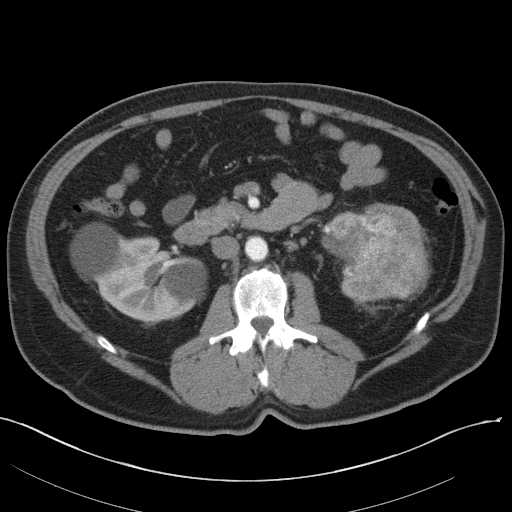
Picture 1: Axial slice of a contrast-enhanced CT, soft-tissue window.
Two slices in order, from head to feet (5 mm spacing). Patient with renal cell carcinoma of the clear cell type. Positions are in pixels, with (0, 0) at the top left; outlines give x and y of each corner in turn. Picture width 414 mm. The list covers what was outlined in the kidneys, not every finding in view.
Cyst in the middle part of the right kidney (no. 1): 4.8 × 4.5 cm; <outline>94 223 104 224 120 236 123 263 121 268 107 275 85 280 71 260 71 243 84 226</outline>. The picture shows the right kidney, <outline>121 237 155 237 159 241 160 249 170 251 173 258 186 258 165 270 161 285 180 303 196 302 185 313 155 323 145 322 122 313 103 300 94 280 121 268 124 252</outline>. Cyst in the middle part of the right kidney (no. 2): 3.8 × 3.6 cm; <outline>188 258 198 260 203 264 206 273 204 294 200 300 180 302 163 287 161 283 162 276 165 270 175 263</outline>. Left kidney: <outline>343 270 363 286 368 294 382 299 359 303 344 295 340 286</outline>. Mass in the left kidney: 9.4 × 7.3 cm; <outline>375 203 402 207 412 212 421 228 423 246 428 254 429 272 425 287 403 299 383 298 369 294 343 270 343 260 331 245 327 224 335 215 343 212 362 213 366 207</outline>.
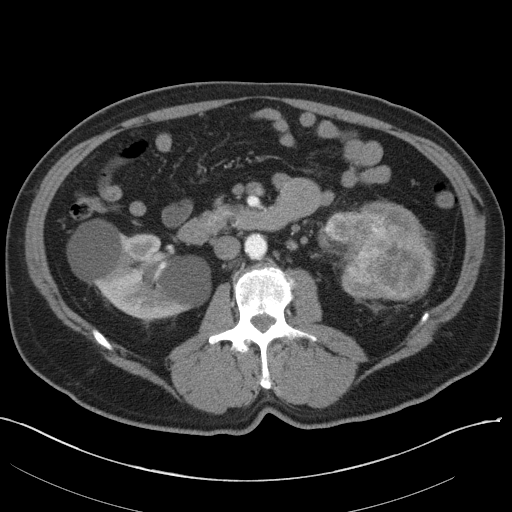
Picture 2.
A cyst in the middle part of the right kidney (no. 1) is seen (5.3 cm in long axis); <outline>98 219 111 224 120 233 125 259 121 270 115 275 90 283 72 271 67 250 71 237 79 225</outline>. The picture shows the right kidney, <outline>121 233 128 237 149 234 159 237 160 250 166 248 173 256 159 273 160 293 165 300 190 308 172 316 149 321 122 312 101 294 93 283 115 275 125 264 126 251</outline>. Cyst in the middle part of the right kidney (no. 2): 4.5 × 4.4 cm; <outline>174 256 198 257 207 263 210 270 209 296 198 305 187 307 165 300 160 293 158 283 160 273</outline>. The picture shows the left kidney, <outline>341 281 350 288 359 288 358 291 368 298 354 298 344 290</outline>. A mass in the left kidney is seen (9.9 × 7.9 cm); <outline>381 200 400 205 412 212 432 247 434 271 424 293 407 300 370 298 358 291 359 288 342 284 344 263 339 252 341 249 329 240 325 231 328 217 335 212 358 211 367 203</outline>.